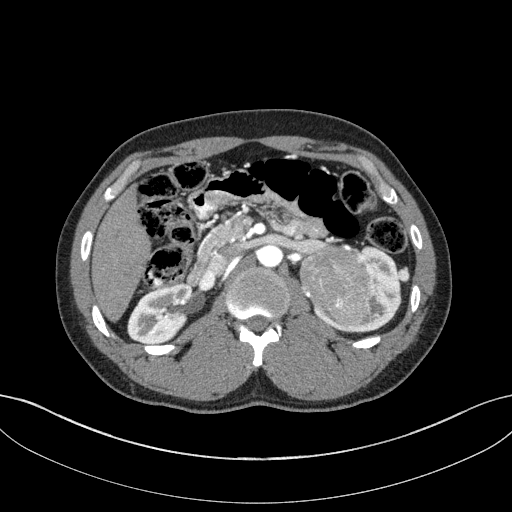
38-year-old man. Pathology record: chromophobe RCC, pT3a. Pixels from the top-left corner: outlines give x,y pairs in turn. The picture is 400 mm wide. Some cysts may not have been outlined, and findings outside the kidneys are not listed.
| Finding | Details | Position |
|---|---|---|
| Right kidney | 60 × 39 mm | outline (183,284,190,287,190,297,184,307,186,320,172,338,162,342,145,343,131,338,128,331,128,323,139,300,148,293,164,287) |
| Left renal mass | 66 mm in long axis, averaging 95 HU | outline (325,245,343,247,353,252,368,276,368,309,366,316,357,323,338,323,314,305,302,287,301,262) |
| Left kidney | – | outline (369,246,386,253,394,260,400,285,400,302,393,318,378,328,362,332,344,331,319,318,313,304,339,324,357,324,366,316,370,297,369,276,357,255,346,248,361,250) |
Arterial-phase CT, axial slice, soft-tissue window (W 400, L 40).